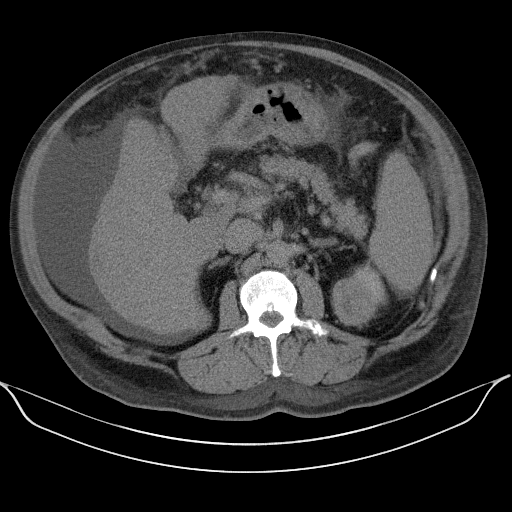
Picture 1: Axial slice of a delayed-phase CT, soft-tissue window (W 360, L 60).
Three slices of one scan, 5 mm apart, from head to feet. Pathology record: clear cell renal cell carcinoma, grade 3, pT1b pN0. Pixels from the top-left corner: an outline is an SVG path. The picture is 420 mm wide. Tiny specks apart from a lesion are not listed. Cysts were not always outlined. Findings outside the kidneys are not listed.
| Finding | Details | Position |
|---|---|---|
| Left renal mass | 43 × 37 mm, about 45 HU | outline M345 278H354L365 283L372 289L377 299L375 314L367 324L360 326L345 325L335 314L331 302L333 286L336 281Z |
| Left kidney | about 55 HU | outline M367 263L376 269L385 286L386 303L376 312L378 300L372 289L357 279L345 277L354 266Z |
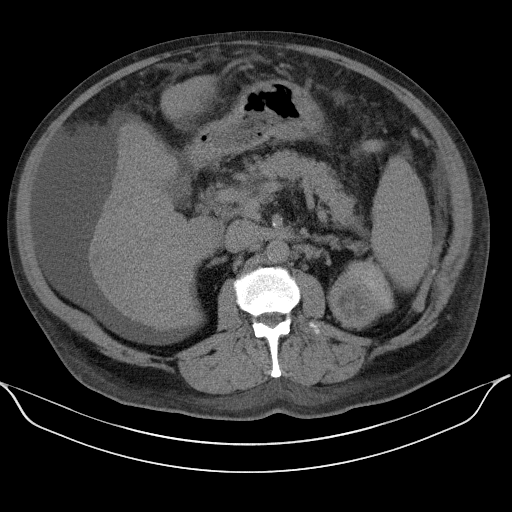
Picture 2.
| Finding | Details | Position |
|---|---|---|
| Left renal mass | 48 × 41 mm, mean 40 HU | outline M343 274L358 276L378 296V317L361 329L341 326L327 301L330 286Z |
| Left kidney | averaging 65 HU | outline M369 258L378 264L393 292L395 304L392 311L379 315V296L358 276L344 273L338 276L348 262Z |
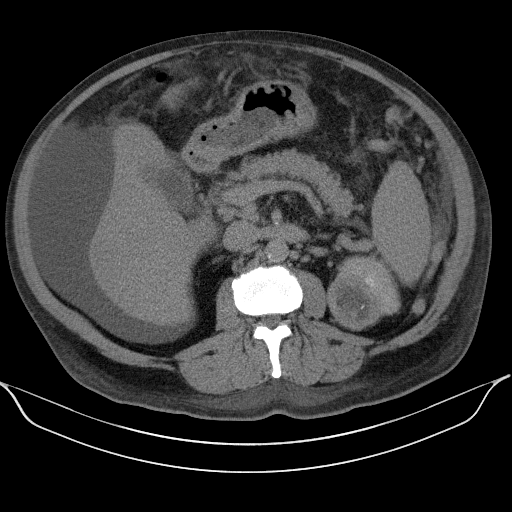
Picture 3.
| Finding | Details | Position |
|---|---|---|
| Left renal mass | 51 × 42 mm, mean 35 HU | outline M345 273L360 275L378 290L381 297V313L378 322L359 330H351L336 323L326 296L330 283L336 276Z |
| Left kidney | about 65 HU | outline M355 254L373 255L384 262L399 288V311L380 317L382 297L378 290L360 274L345 272L336 276L337 264L347 256Z |